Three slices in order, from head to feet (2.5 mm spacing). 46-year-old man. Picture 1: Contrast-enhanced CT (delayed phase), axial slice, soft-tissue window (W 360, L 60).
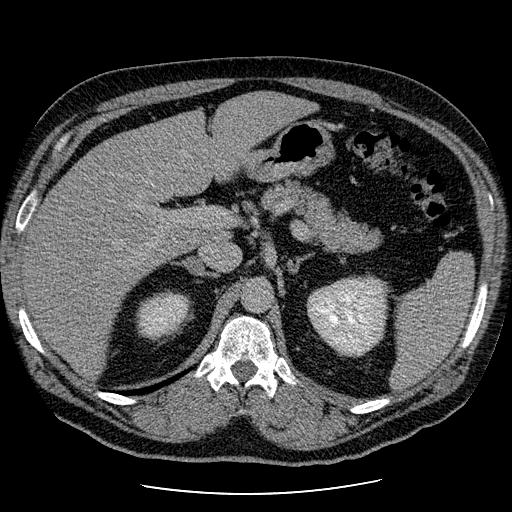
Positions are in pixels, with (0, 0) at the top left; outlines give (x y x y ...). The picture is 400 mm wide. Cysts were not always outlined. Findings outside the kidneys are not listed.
- Right kidney: 50 × 35 mm; outline (167 289 188 295 191 302 189 312 175 333 155 340 137 334 134 320 141 300)
- Left kidney: 68 mm in long axis; outline (369 274 387 281 389 288 388 309 383 338 360 356 339 354 321 338 307 315 306 303 309 294 317 288 350 276)
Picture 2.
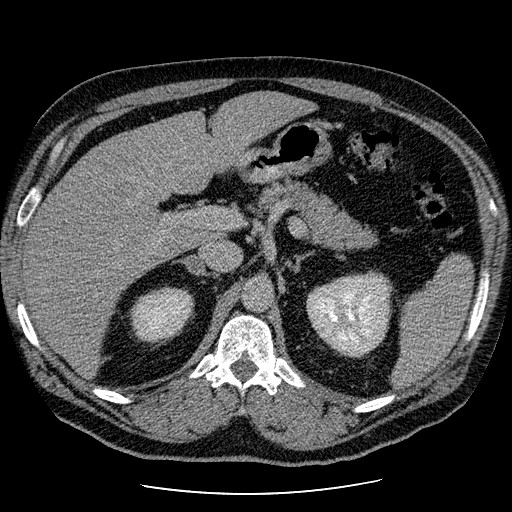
- Right kidney: 55 mm in long axis; outline (164 286 187 290 194 304 191 315 180 333 167 340 153 343 138 340 134 335 129 315 134 300 151 290)
- Left kidney: 72 × 67 mm; outline (372 271 387 276 392 285 391 313 382 342 359 357 342 355 325 343 308 318 306 301 308 293 315 287 341 276)
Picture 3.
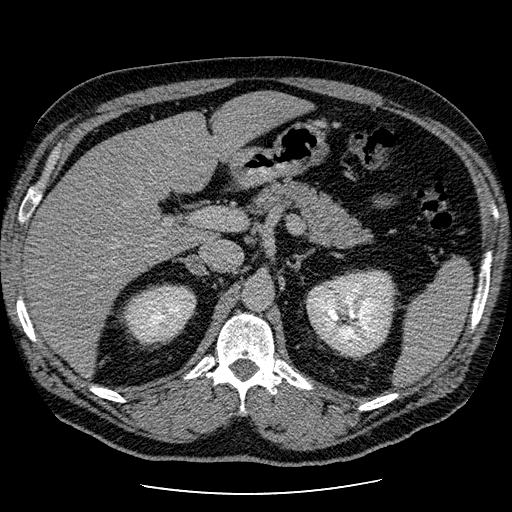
- Right kidney: 62 mm in long axis; outline (167 283 190 288 196 300 194 312 180 333 167 342 141 344 127 332 127 327 120 319 127 300 151 286)
- Left kidney: 74 mm in long axis; outline (371 269 387 272 395 284 396 292 387 337 381 345 360 358 339 354 318 337 310 323 305 303 308 291 335 276)